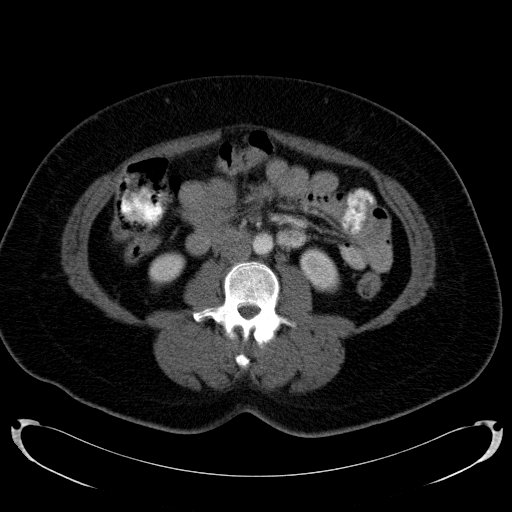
Picture 1: Axial slice of a contrast-enhanced CT, soft-tissue window.
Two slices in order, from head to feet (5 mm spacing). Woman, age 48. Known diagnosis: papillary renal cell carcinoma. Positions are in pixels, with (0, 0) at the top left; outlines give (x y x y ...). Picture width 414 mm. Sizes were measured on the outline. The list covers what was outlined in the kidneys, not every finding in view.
Right kidney: 3.5 × 2.4 cm; outline (175 252 182 254 185 259 185 265 180 275 169 283 159 287 154 287 148 276 150 263 163 253). Left kidney: 4.2 × 2.5 cm; outline (310 248 323 250 333 261 339 275 339 287 334 292 317 290 304 275 300 266 300 259 304 250).
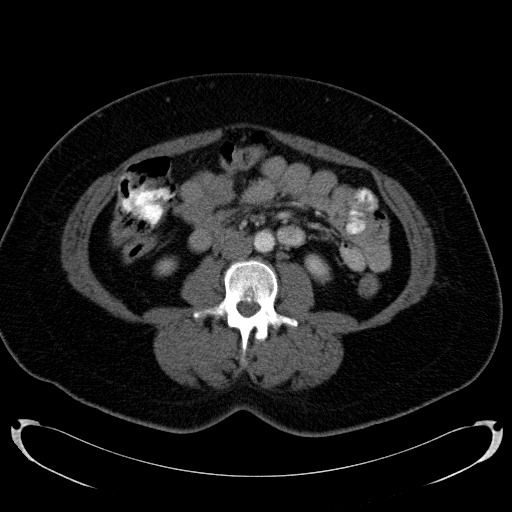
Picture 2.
The picture shows the right kidney, 2.3 cm in long axis; outline (166 256 176 257 178 264 177 269 172 274 163 276 154 275 153 267 155 263 161 258). The picture shows the left kidney, 2.9 × 1.8 cm; outline (309 253 316 253 321 255 330 267 331 280 323 284 314 281 303 265 304 256).